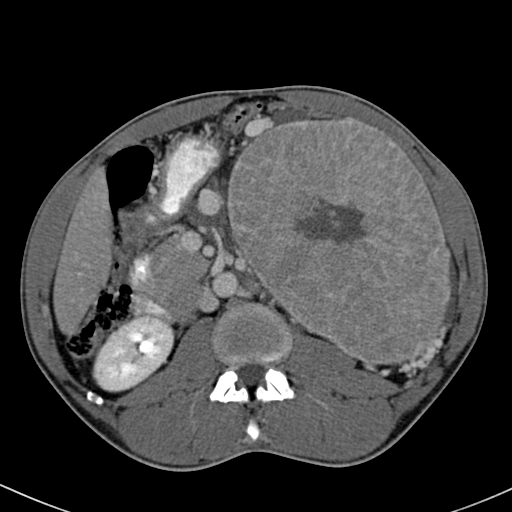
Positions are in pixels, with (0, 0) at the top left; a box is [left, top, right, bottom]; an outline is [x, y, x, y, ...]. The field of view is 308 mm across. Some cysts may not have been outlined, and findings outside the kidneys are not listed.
Right kidney: 57 × 36 mm, mean 215 HU; outline [140, 317, 158, 318, 170, 325, 175, 337, 166, 363, 134, 387, 120, 392, 108, 392, 95, 382, 92, 376, 93, 360, 113, 330, 128, 320]. Region outlined for the tumor in the left kidney (part 1 of 2): outline [305, 120, 351, 120, 370, 131, 378, 132, 397, 151, 385, 148, 380, 137, 370, 144, 363, 158, 367, 162, 364, 166, 368, 168, 364, 174, 368, 177, 366, 183, 373, 181, 387, 187, 391, 184, 393, 185, 405, 183, 403, 176, 399, 178, 396, 177, 398, 172, 398, 162, 400, 162, 400, 167, 404, 159, 409, 163, 409, 188, 412, 188, 417, 184, 428, 192, 450, 254, 450, 297, 446, 305, 444, 321, 432, 343, 418, 358, 398, 364, 372, 364, 351, 357, 322, 336, 307, 331, 294, 321, 263, 287, 233, 237, 228, 212, 228, 187, 234, 162, 239, 153, 254, 138, 282, 123]. The region outlined for the tumor in the left kidney (part 2 of 2) is seen; box [384, 176, 392, 181].
Tissue diagnosis of the tumor in the left kidney: chromophobe RCC.
Contrast-enhanced CT, axial slice, soft-tissue window (W 450, L 110).